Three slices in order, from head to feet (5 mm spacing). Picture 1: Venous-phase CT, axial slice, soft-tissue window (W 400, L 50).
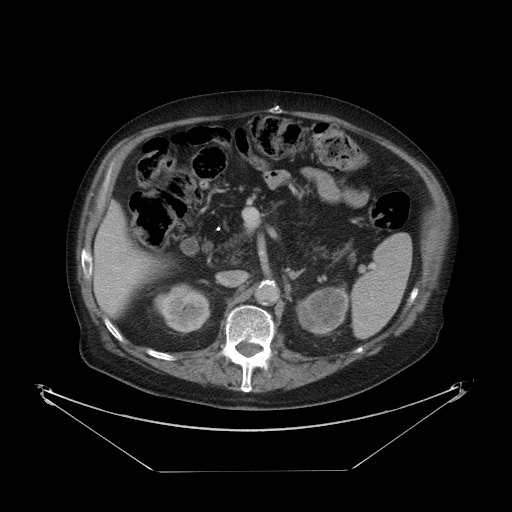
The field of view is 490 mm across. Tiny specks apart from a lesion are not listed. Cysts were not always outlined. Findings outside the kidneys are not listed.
- Right kidney: 56 × 44 mm, about 80 HU
- Tumor in the upper pole of the left kidney: 51 × 41 mm, mean 40 HU
- Left kidney
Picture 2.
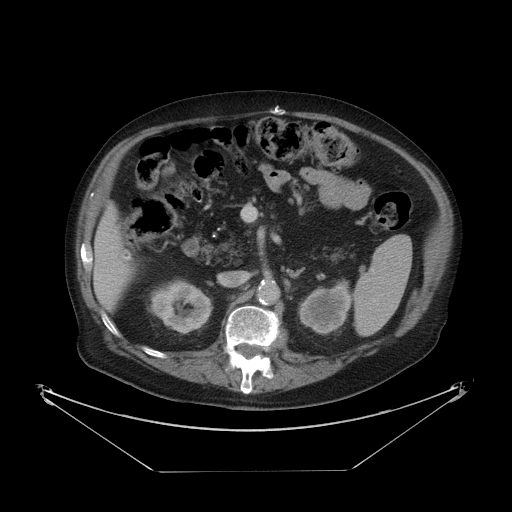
- Right kidney: 61 × 48 mm, about 75 HU
- Tumor in the upper pole of the left kidney: 46 mm in long axis, about 50 HU
- Left kidney: mean 80 HU
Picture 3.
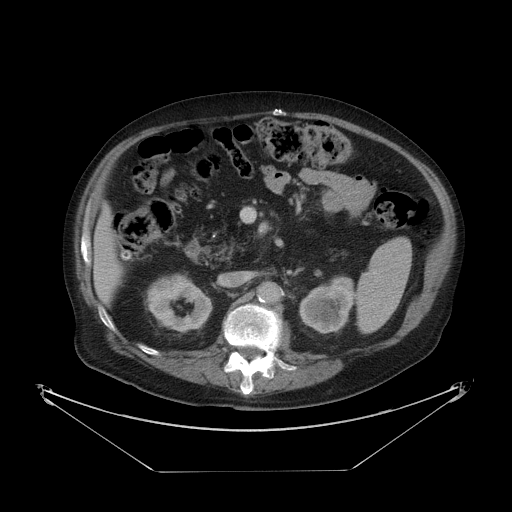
- Right kidney: 65 mm in long axis, averaging 85 HU
- Tumor in the upper pole of the left kidney: 32 × 25 mm, averaging 35 HU
- Left kidney: averaging 85 HU
Tissue diagnosis of the tumor in the upper pole of the left kidney: papillary RCC.